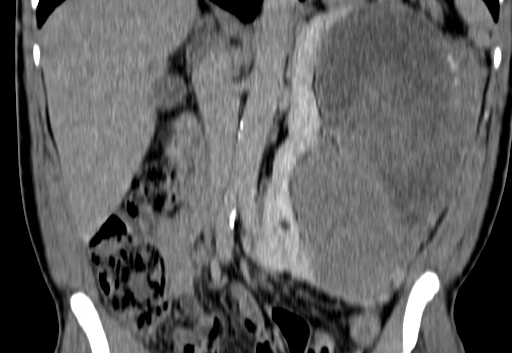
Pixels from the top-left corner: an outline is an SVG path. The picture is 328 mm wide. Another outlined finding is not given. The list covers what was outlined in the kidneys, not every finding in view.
FINDINGS:
1. The picture shows the right kidney, 14 × 12 mm, mean 75 HU; outline M180 142V154L175 159L167 160L164 154L165 143Z.
2. The picture shows the left kidney, averaging 120 HU; outline M318 14H325L327 20L317 34L310 68L313 78L315 102L326 137L320 144L310 147L300 155L291 171L288 181L290 204L293 208L299 232L300 250L306 264L307 276L306 280H303L290 275L287 271H270L262 267L254 257L252 241L259 228L264 189L273 173L276 152L288 136L287 114L290 103L288 67L293 55L296 36L312 17Z.
Contrast-enhanced CT (delayed phase), coronal reformat, soft-tissue window (W 300, L 70).